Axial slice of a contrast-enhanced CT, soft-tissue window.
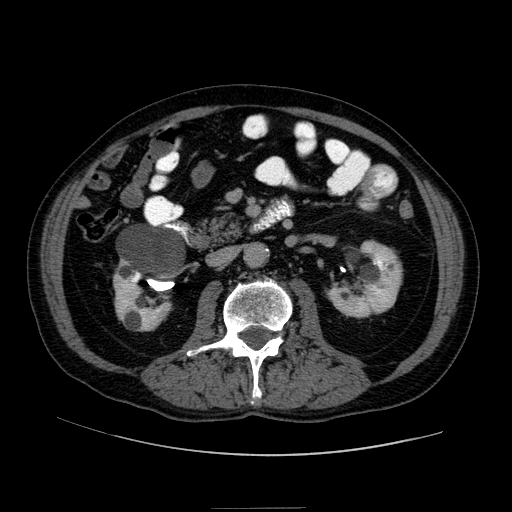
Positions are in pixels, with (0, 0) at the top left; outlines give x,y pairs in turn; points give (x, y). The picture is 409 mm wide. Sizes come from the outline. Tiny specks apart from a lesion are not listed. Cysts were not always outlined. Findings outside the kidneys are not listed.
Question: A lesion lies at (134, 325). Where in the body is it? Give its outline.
Answer: Cyst in the middle part of the right kidney (no. 1), 1.7 cm in long axis; outline (132,310,141,316,141,326,137,330,127,329,124,323,124,316).
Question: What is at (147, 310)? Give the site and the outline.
Answer: Right kidney; outline (119,258,127,263,117,269,119,276,124,280,136,271,147,276,176,276,170,294,172,309,154,330,138,331,142,316,133,309,123,316,126,328,116,316,113,275).
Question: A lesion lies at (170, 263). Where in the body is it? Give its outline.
Answer: Cyst in the middle part of the right kidney (no. 2), 5.9 cm in long axis; outline (138,223,170,228,183,239,185,252,182,269,175,276,168,277,155,276,148,272,143,274,135,270,124,279,119,276,118,269,128,263,117,252,116,239,124,228).
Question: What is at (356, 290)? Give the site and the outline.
Answer: Left kidney; outline (373,239,391,247,398,256,403,270,402,284,393,306,380,314,371,314,368,317,357,318,341,314,333,307,324,292,324,288,329,287,331,284,331,271,335,282,344,279,352,284,353,279,359,275,364,282,375,284,379,280,381,272,377,266,370,262,369,258,360,256,355,264,355,268,353,272,347,269,341,273,339,267,341,265,346,268,346,256,356,253,362,242,365,240).
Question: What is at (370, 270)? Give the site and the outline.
Answer: Cyst in the middle part of the left kidney, 1.8 × 1.6 cm; outline (370,263,379,269,379,278,375,283,367,283,361,278,360,270,362,265).